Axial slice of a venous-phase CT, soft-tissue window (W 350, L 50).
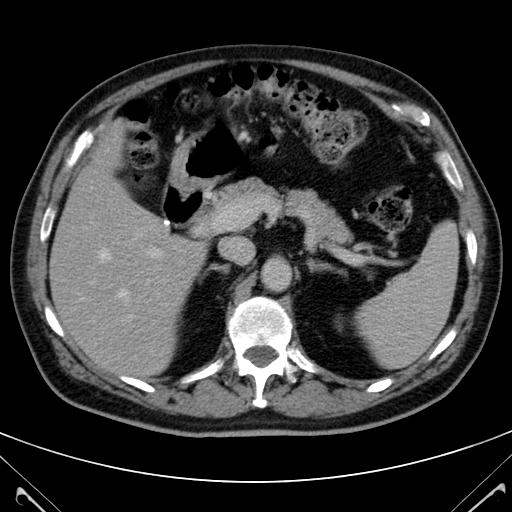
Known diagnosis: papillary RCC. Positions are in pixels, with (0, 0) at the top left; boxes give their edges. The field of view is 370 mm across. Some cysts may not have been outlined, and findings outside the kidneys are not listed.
A small part of the left kidney is seen; box (left=338, top=325, right=339, bottom=326).